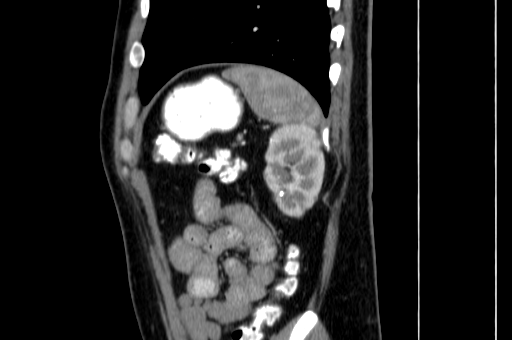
Sagittal reformat of an arterial-phase CT, soft-tissue window (W 350, L 50).
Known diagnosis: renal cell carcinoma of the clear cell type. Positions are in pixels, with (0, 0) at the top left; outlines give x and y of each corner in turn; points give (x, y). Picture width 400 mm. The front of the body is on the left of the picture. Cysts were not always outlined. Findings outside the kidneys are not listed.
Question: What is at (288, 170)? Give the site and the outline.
Answer: Left kidney, 74 mm in long axis; <outline>291 124 304 124 316 130 321 143 324 167 320 191 315 201 297 218 284 214 277 206 264 177 267 163 265 156 269 139 277 128</outline>.